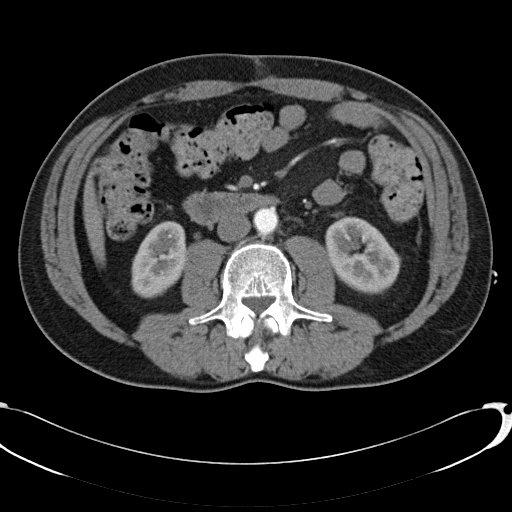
Picture 1: Axial slice of a contrast-enhanced CT (arterial phase), soft-tissue window (W 400, L 50).
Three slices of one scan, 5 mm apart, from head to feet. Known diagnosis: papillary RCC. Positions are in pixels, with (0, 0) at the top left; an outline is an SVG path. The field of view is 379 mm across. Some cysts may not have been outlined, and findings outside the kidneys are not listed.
Right kidney: 61 × 37 mm, mean 85 HU; outline M162 222H175L182 226L184 233L185 259L181 274L161 295L150 298L142 297L132 287L134 257L151 229Z. The left kidney is seen (64 mm in long axis, mean 85 HU); outline M344 217H355L366 220L381 232L399 258L398 273L388 289L381 293H365L337 278L325 244V233L330 224Z.
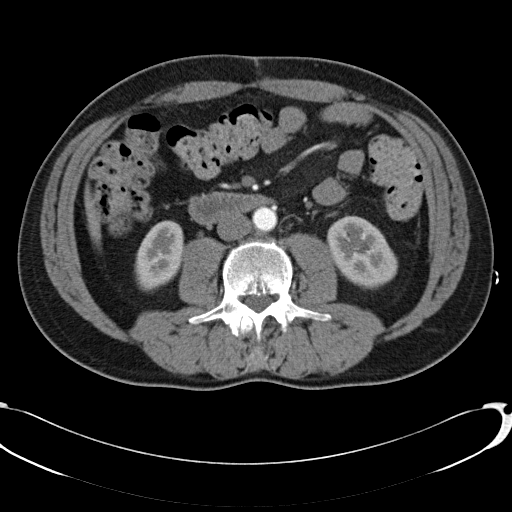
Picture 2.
The picture shows the right kidney, 56 × 34 mm, mean 85 HU; outline M166 220L179 224L183 238L178 270L166 283L152 290H142L135 273L138 249L153 225Z. Left kidney: 61 × 44 mm, averaging 85 HU; outline M345 216H356L377 227L396 258L395 276L375 288H364L345 278L335 264L327 241V231L333 222Z.
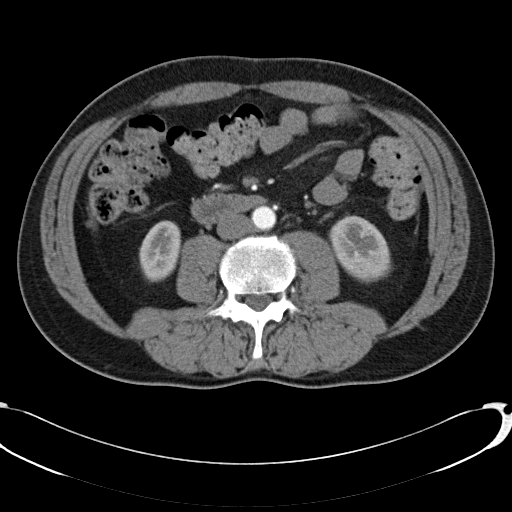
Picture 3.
The right kidney is seen (47 × 29 mm, about 90 HU); outline M170 221L177 225L180 236L176 263L167 277L150 281L141 269L140 247L154 224Z. The picture shows the left kidney, 55 × 39 mm, mean 85 HU; outline M347 216H357L375 225L383 236L389 252L391 268L387 276L375 281L365 282L345 271L336 258L329 238L330 229L336 221Z.